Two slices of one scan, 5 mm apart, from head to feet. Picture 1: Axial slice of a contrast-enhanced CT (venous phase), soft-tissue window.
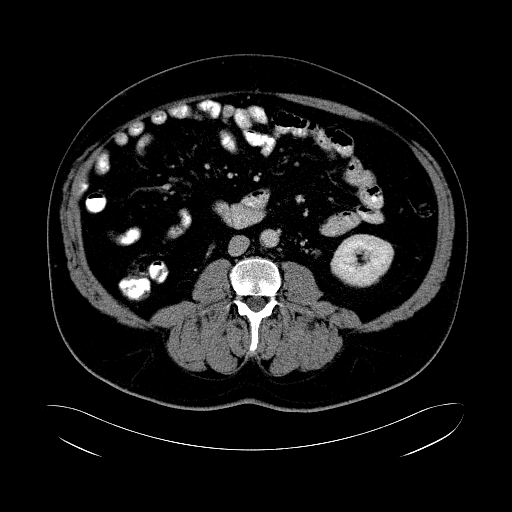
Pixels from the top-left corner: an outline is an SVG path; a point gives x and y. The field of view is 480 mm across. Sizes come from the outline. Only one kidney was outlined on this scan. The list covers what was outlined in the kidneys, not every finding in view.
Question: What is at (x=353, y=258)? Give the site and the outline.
Answer: Left kidney, 6.3 cm in long axis; outline M354 234H368L389 242L393 249L392 260L385 273L373 284L362 287L344 283L330 269L334 251L343 239Z.
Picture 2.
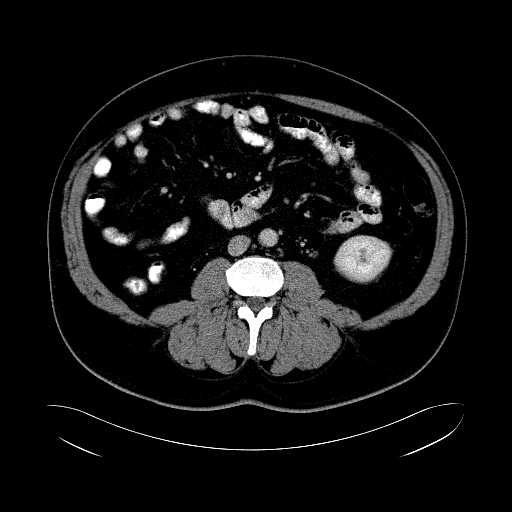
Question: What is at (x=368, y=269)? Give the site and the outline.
Answer: Left kidney, 5.7 × 4.5 cm; outline M368 235L389 244L392 251L388 264L377 277L366 282L351 281L335 269V254L348 238Z.